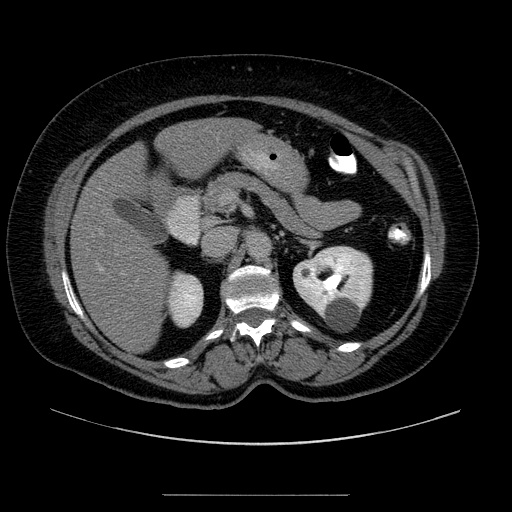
Picture 1: Contrast-enhanced CT (delayed phase), axial slice, soft-tissue window (W 400, L 90).
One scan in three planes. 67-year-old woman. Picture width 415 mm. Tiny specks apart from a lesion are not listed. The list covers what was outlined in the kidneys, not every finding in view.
FINDINGS:
1. Right kidney: 49 × 31 mm, about 160 HU.
2. The picture shows a cyst in the upper pole of the left kidney (no. 1), 9 × 8 mm.
3. The left kidney is seen (68 × 63 mm).
4. Cyst in the upper pole of the left kidney (no. 2): 30 × 29 mm, mean 20 HU.
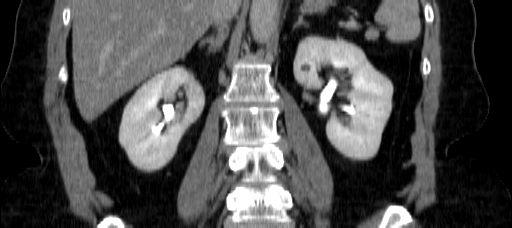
Picture 2: Delayed-phase CT, coronal reformat, soft-tissue window (W 400, L 90).
FINDINGS:
1. Right kidney: 93 × 57 mm.
2. A cyst in the upper pole of the left kidney (no. 1) is seen (8 × 5 mm).
3. The picture shows the left kidney, 112 × 62 mm.
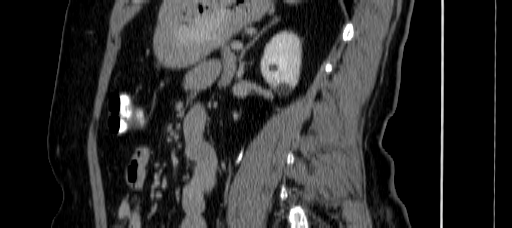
Picture 3: Contrast-enhanced CT (delayed phase), sagittal reformat, soft-tissue window (W 400, L 90).
FINDINGS:
1. Cyst in the upper pole of the left kidney (no. 1): 9 mm in long axis.
2. The picture shows the left kidney, 52 × 35 mm, averaging 160 HU.
3. The picture shows a left renal cyst, 15 mm in long axis, averaging 5 HU.
Over the whole scan the cyst in the upper pole of the left kidney (no. 1) measures 9 × 8 × 5 mm (long axis, short axis, height), about 0.3 mL.